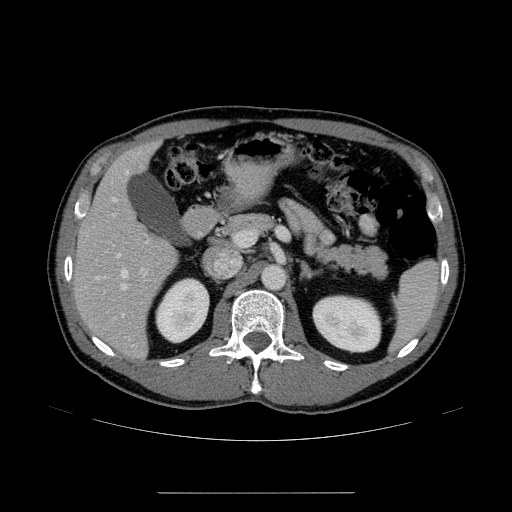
Picture 1: Axial slice of a contrast-enhanced CT, soft-tissue window (W 400, L 90).
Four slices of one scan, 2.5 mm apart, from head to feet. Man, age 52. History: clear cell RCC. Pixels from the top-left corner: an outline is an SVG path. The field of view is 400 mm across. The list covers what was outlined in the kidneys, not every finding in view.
The right kidney is seen (54 mm in long axis, averaging 190 HU); outline M186 277L194 278L204 284L208 294L206 317L194 334L179 343H173L163 338L157 328V306L174 283Z. The left kidney is seen (59 × 44 mm, about 185 HU); outline M337 295L371 301L380 321V337L377 346L360 352L335 347L325 340L314 323L312 313L314 305L325 297Z.
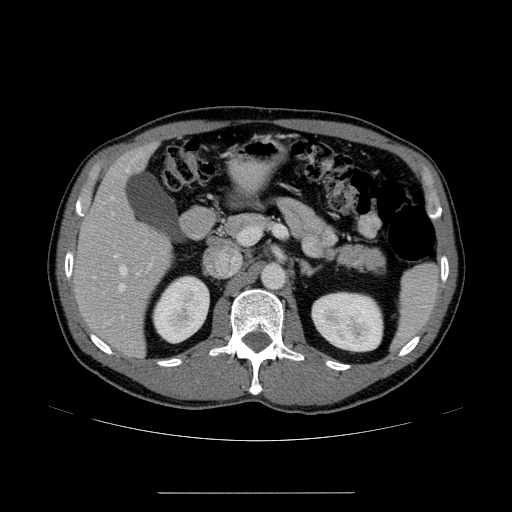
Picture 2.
Right kidney: 56 mm in long axis, about 185 HU; outline M195 276L204 282L209 295L204 323L183 341L167 342L157 334L153 323L157 300L176 278Z. Left kidney: 61 × 49 mm, mean 185 HU; outline M339 292L371 297L382 316V336L378 346L367 351H350L329 343L317 331L311 317L315 300Z.
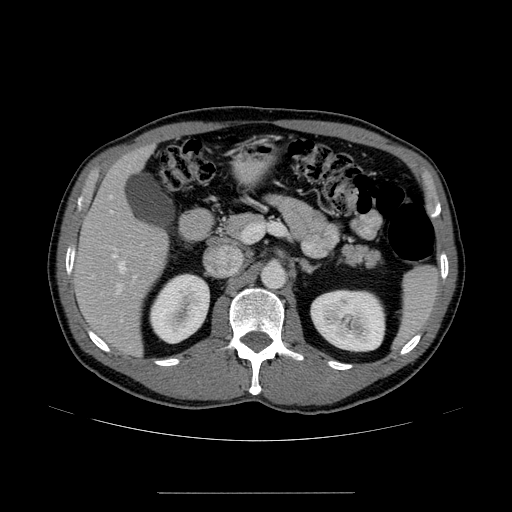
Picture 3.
The right kidney is seen (59 × 43 mm, mean 180 HU); outline M174 276H199L209 291L204 322L194 333L178 343L163 341L150 323V309L157 294Z. The left kidney is seen (64 × 51 mm, averaging 175 HU); outline M336 290L371 292L380 300L384 312L385 329L380 345L371 350L353 351L328 343L311 319L310 307L313 300Z.
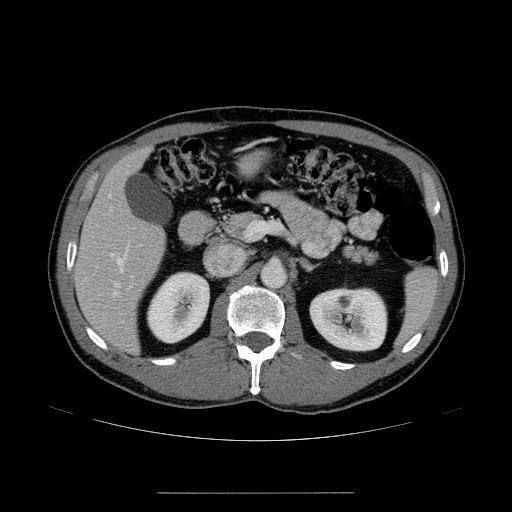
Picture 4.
The picture shows the right kidney, 61 mm in long axis; outline M179 272L202 276L209 288V300L203 322L195 332L178 342L165 343L158 340L148 326L146 315L158 286L169 276Z. The left kidney is seen (65 × 53 mm); outline M365 287L376 291L384 301L387 313L386 332L379 347L362 351L336 347L325 340L310 318L311 301L325 291Z.